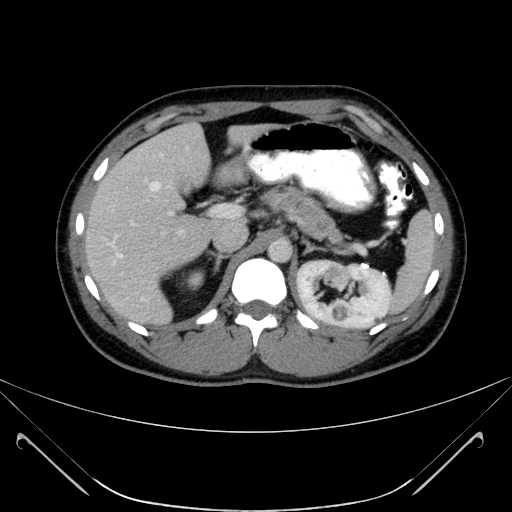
Picture 1: Axial slice of a venous-phase CT, soft-tissue window (W 360, L 60).
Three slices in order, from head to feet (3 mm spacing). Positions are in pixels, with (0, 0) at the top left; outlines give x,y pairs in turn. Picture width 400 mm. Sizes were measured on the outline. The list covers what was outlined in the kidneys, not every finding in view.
[{"finding": "right kidney", "details": "21 mm in long axis, about 65 HU", "outline": "(198,269,204,272,203,283,195,290,189,289,185,284,181,284,182,275,185,276,189,272)"}, {"finding": "left kidney", "details": "78 × 53 mm, about 160 HU", "outline": "(325,259,343,265,364,263,382,272,390,284,392,298,386,316,381,319,374,318,374,323,366,328,350,328,314,319,304,310,298,292,297,274,301,265,311,260)"}]
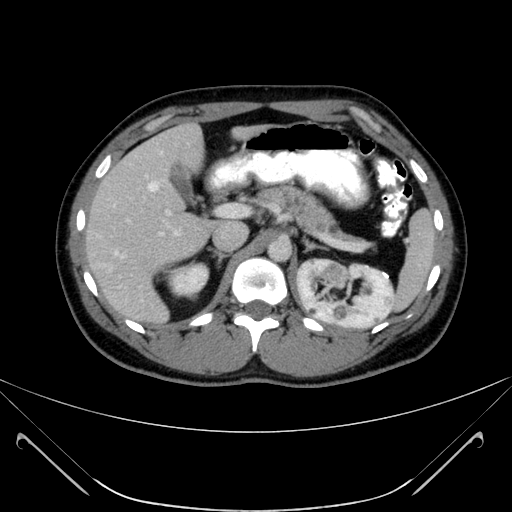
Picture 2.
[{"finding": "right kidney", "details": "37 mm in long axis", "outline": "(193,260,204,262,208,268,209,274,204,288,198,293,194,292,191,294,190,299,183,297,177,298,170,293,163,278,166,272,172,268)"}, {"finding": "left kidney", "details": "80 mm in long axis", "outline": "(314,258,324,258,345,267,357,263,382,271,388,275,394,291,390,313,368,328,322,322,312,316,316,311,315,308,310,308,306,313,301,304,297,274,301,263,307,260,313,264)"}]
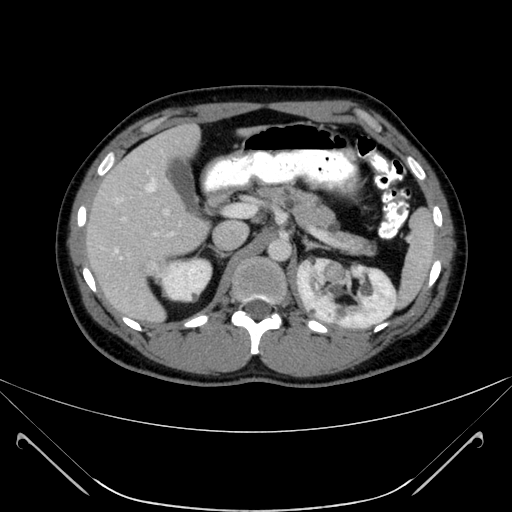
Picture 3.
[{"finding": "outer part of the mass in the upper pole of the right kidney", "details": "21 × 19 mm", "outline": "(153,256,163,257,169,261,169,267,167,273,159,280,155,280,146,275,144,269,146,260)"}, {"finding": "right kidney", "details": "47 × 36 mm, about 165 HU", "outline": "(196,255,210,261,212,268,210,279,200,296,191,293,193,301,179,302,162,297,155,281,167,274,170,261)"}, {"finding": "left kidney", "details": "82 × 52 mm", "outline": "(317,258,331,260,325,267,324,276,331,284,327,281,325,286,336,297,336,302,342,305,354,303,354,296,360,285,359,281,355,277,351,278,348,283,340,284,340,281,346,275,345,268,359,264,381,270,388,276,396,291,396,305,393,312,385,320,367,328,350,328,336,323,326,323,311,316,315,312,314,309,310,309,306,313,298,291,297,273,301,261,305,259,312,266)"}]